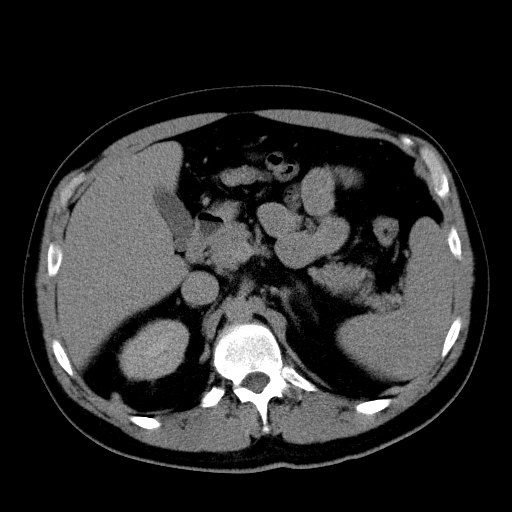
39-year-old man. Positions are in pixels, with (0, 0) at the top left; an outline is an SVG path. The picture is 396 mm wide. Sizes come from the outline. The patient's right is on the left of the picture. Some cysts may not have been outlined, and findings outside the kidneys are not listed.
- Right kidney: 6.1 cm in long axis, mean 85 HU; outline M155 319H171L186 326L189 333L183 359L174 371L152 380L129 379L122 372L118 355L123 343L147 322Z
Axial slice of a contrast-enhanced CT (delayed phase), soft-tissue window (W 300, L 70).